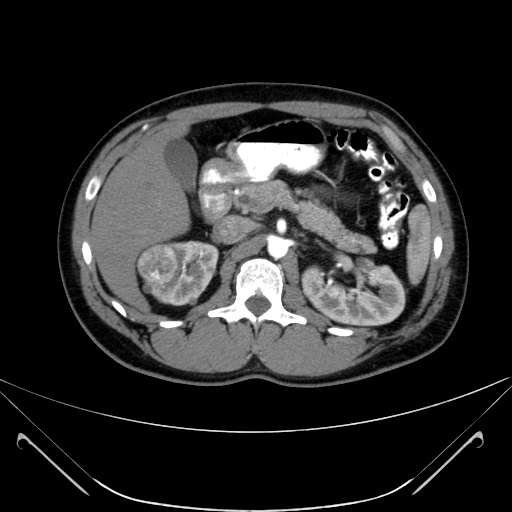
Picture 1: Axial slice of an arterial-phase CT, soft-tissue window (W 350, L 50), mean of 3 thin slices.
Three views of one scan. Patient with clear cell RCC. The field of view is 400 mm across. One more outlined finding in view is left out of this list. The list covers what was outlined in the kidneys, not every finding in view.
Tumor in the upper pole of the right kidney: 42 × 32 mm. Right kidney. A right renal cyst is seen (8 mm in long axis). The picture shows the left kidney (part 1 of 2), 6 × 4 mm. Left kidney (part 2 of 2): 84 × 53 mm.
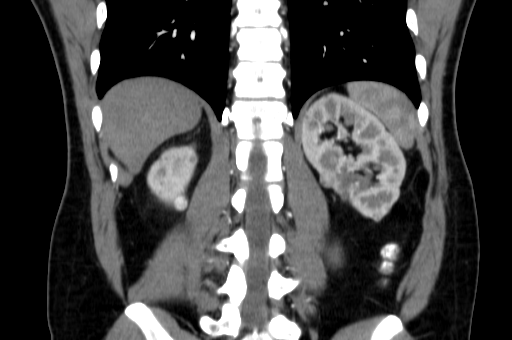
Picture 2: Arterial-phase CT, coronal reformat, soft-tissue window.
The picture shows the right kidney, 54 × 34 mm. A right renal cyst is seen (7 × 5 mm). Outer part of the cyst in the lower pole of the left kidney: 18 × 9 mm. Left kidney: 108 × 67 mm.
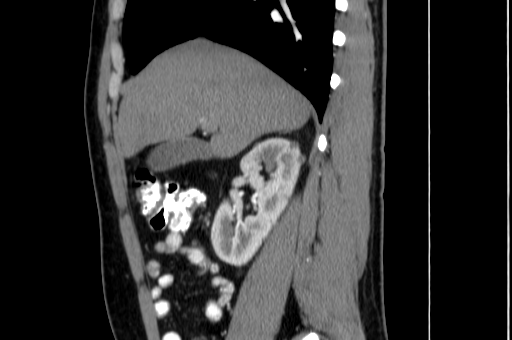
Picture 3: Sagittal reformat of a contrast-enhanced CT (arterial phase), soft-tissue window.
Right kidney. A right renal cyst is seen (9 mm in long axis).
Over the whole scan the right renal cyst measures 8 × 7 mm across and 9 mm from top to bottom, about 0.2 mL.